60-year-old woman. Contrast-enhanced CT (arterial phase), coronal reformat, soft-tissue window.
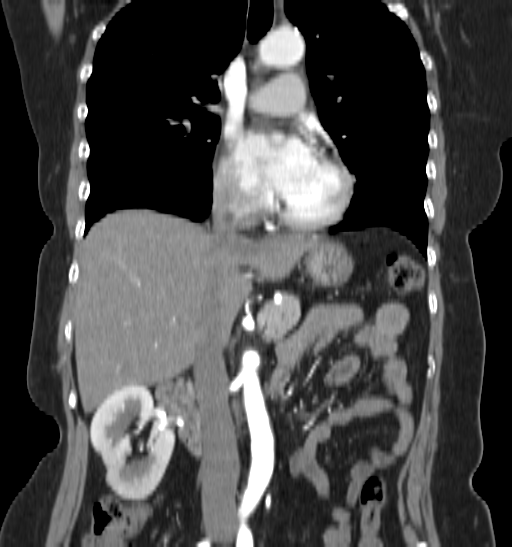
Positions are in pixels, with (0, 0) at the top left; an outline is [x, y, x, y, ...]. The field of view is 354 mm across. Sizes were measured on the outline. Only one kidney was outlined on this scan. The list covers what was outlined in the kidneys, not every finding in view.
Right kidney: 8.0 × 6.0 cm; outline [123, 386, 148, 387, 155, 403, 168, 416, 175, 435, 173, 450, 163, 476, 152, 493, 145, 498, 121, 498, 114, 493, 105, 480, 106, 470, 102, 457, 90, 440, 90, 422, 94, 411, 106, 396].